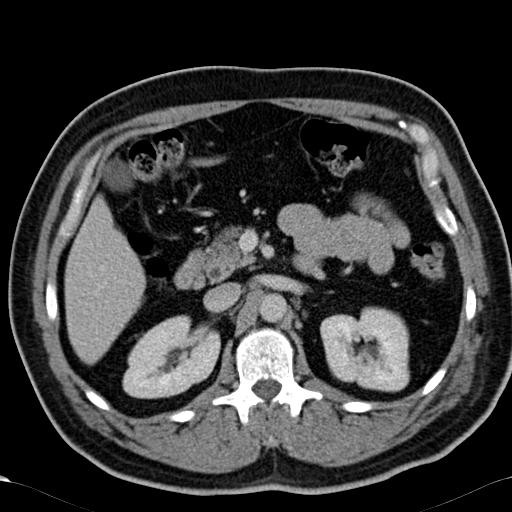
Picture 1: Contrast-enhanced CT, axial slice, soft-tissue window (W 350, L 50).
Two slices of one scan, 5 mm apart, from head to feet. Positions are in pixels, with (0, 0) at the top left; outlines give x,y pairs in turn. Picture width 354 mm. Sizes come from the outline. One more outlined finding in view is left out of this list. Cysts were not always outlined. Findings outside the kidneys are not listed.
- Right kidney: 7.6 × 5.0 cm; outline (186,316,190,319,192,329,204,324,218,332,220,342,218,356,212,371,202,381,193,384,186,391,167,397,140,398,125,391,123,379,130,352,153,326,172,317)
- Left kidney: 7.4 × 6.0 cm, averaging 115 HU; outline (366,307,384,308,396,313,404,321,408,332,408,384,399,391,386,392,337,379,326,362,320,333,321,321,340,313,358,319,361,309)
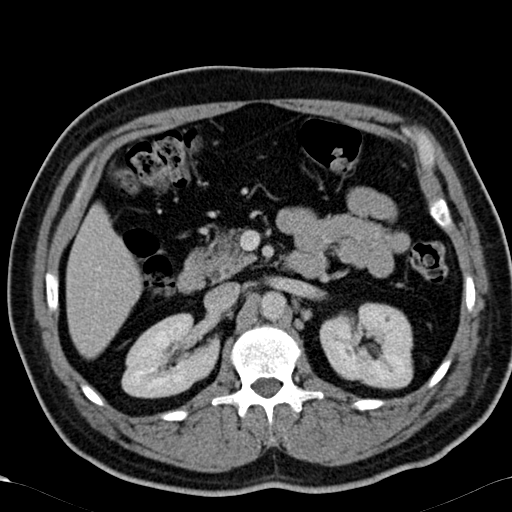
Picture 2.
- Right kidney: 7.5 cm in long axis; outline (189,313,194,323,201,326,204,334,190,351,205,344,208,338,218,339,218,355,213,368,204,378,180,393,163,397,138,397,128,394,121,385,126,358,132,344,151,325,169,316)
- Left kidney: 7.4 × 6.1 cm; outline (364,303,384,304,401,311,410,324,412,334,412,377,410,383,399,388,382,388,343,378,330,366,322,348,319,333,322,322,342,312,355,315)